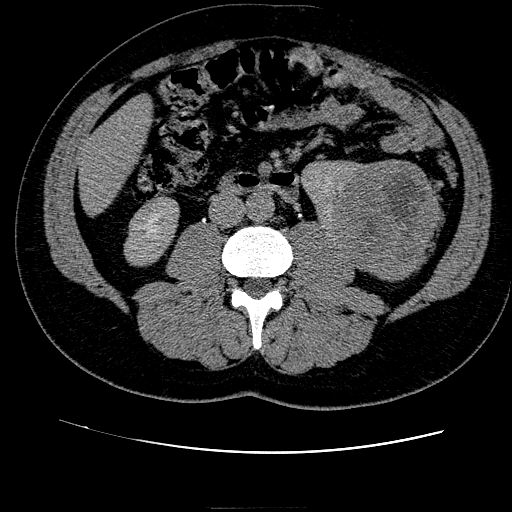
Picture 1: Axial slice of a contrast-enhanced CT (delayed phase), soft-tissue window (W 300, L 70), mean of 5 thin slices.
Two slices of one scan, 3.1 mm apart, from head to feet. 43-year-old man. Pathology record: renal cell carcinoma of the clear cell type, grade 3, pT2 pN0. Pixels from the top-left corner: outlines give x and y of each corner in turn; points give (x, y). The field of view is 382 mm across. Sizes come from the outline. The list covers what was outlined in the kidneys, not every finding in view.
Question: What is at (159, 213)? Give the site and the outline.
Answer: Right kidney, 58 × 35 mm, about 90 HU; <outline>166 196 176 200 179 215 171 242 155 261 145 265 131 264 125 256 124 244 129 222 134 214 148 200</outline>.
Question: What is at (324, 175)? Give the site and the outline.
Answer: Left kidney, averaging 85 HU; <outline>322 160 347 160 359 163 342 180 326 223 322 227 314 206 302 185 302 171 308 164</outline>.
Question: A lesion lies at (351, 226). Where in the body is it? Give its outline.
Answer: Mass in the left kidney, 92 × 88 mm, mean 50 HU; <outline>393 159 415 164 425 173 438 196 440 218 425 249 425 262 409 276 391 281 361 270 346 260 332 246 323 228 340 184 349 171 360 164</outline>.
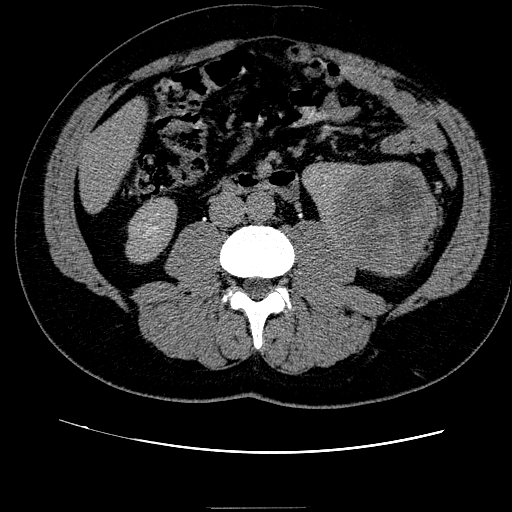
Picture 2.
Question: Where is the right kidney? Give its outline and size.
Answer: <outline>165 197 174 200 177 216 166 247 152 260 139 263 130 261 125 251 128 237 127 230 135 212 151 199</outline>, 56 mm in long axis, averaging 90 HU.
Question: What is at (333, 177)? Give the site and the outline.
Answer: Left kidney, averaging 85 HU; <outline>321 161 356 164 337 190 329 207 328 220 324 225 302 181 303 171 309 165</outline>.
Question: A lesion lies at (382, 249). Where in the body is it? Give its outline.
Answer: Mass in the left kidney, 88 × 83 mm, mean 50 HU; <outline>383 162 405 162 420 170 434 197 437 225 427 241 423 257 409 271 396 276 379 275 358 267 335 247 325 225 337 190 355 167</outline>.